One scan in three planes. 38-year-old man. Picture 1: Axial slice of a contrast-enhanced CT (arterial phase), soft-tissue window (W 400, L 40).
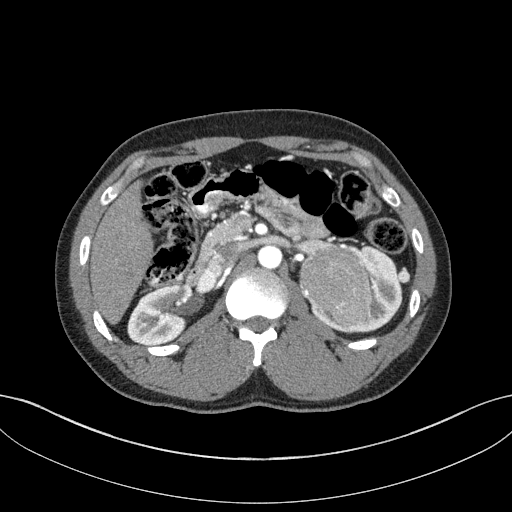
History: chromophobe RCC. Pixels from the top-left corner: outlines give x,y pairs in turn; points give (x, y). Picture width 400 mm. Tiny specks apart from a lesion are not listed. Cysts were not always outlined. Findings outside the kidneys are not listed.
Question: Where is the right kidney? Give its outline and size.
Answer: Outline (185,285,190,287,191,294,183,308,185,322,174,339,158,344,144,344,130,338,128,323,141,297,166,286), 61 × 41 mm.
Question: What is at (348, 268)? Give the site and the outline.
Answer: Tumor in the left kidney, 66 mm in long axis; outline (325,245,336,245,354,252,366,272,370,294,368,311,357,323,337,322,307,299,301,287,301,264).
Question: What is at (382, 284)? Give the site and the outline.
Answer: Left kidney; outline (372,247,386,253,394,262,401,289,401,302,388,323,373,330,347,332,335,329,313,314,310,301,339,324,350,325,362,321,368,314,371,300,369,278,358,255,348,248).
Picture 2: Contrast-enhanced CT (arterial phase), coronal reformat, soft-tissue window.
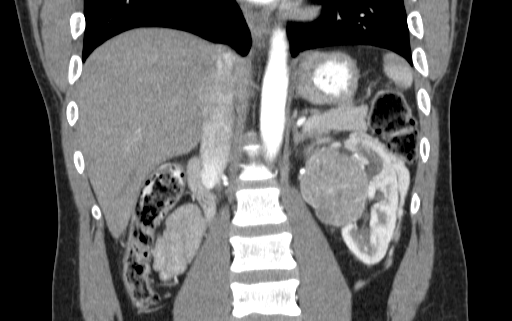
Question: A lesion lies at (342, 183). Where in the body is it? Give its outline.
Answer: Tumor in the left kidney, 65 × 54 mm; outline (320,147,337,148,360,161,367,177,364,209,358,218,340,227,321,222,313,207,301,195,299,176,305,161).
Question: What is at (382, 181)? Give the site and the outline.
Answer: Left kidney; outline (350,136,372,138,380,143,396,162,398,197,396,225,385,255,376,264,368,265,356,260,343,241,340,229,358,218,365,209,368,176,360,161,337,147,320,146,308,158,309,148,315,145,321,138,329,138,341,143).
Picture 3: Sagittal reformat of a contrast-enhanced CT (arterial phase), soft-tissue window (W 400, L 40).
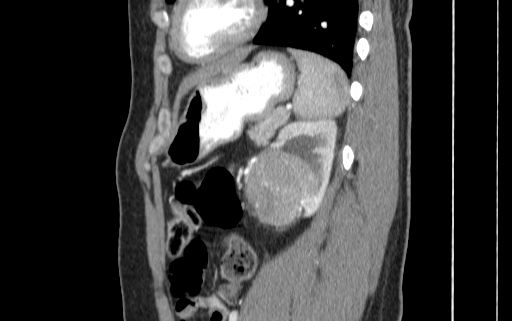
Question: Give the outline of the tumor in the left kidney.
Answer: Outline (269,147,300,157,320,180,317,191,303,201,299,218,284,229,260,222,252,214,245,195,245,179,250,165,261,150), 66 mm in long axis.
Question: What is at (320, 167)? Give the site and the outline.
Answer: Left kidney; outline (334,120,337,128,336,140,322,200,315,214,300,216,303,201,317,191,321,182,319,175,301,158,308,149,306,139,301,136,292,139,284,146,284,151,270,146,275,141,279,130,289,123).
Over the whole scan the tumor in the left kidney measures 67 × 52 × 66 mm (long axis, short axis, height), about 95 mL.